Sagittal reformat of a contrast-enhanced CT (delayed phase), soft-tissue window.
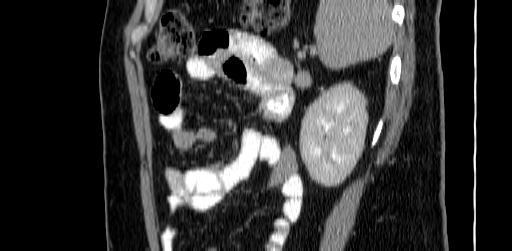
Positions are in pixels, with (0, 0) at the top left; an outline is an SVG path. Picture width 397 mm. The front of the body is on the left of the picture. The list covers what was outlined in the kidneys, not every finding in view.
Left kidney: 85 mm in long axis; outline M348 80L362 90L367 100L368 120L364 147L355 166L339 185L323 186L311 178L301 157L299 143L302 121L310 104L322 90Z.